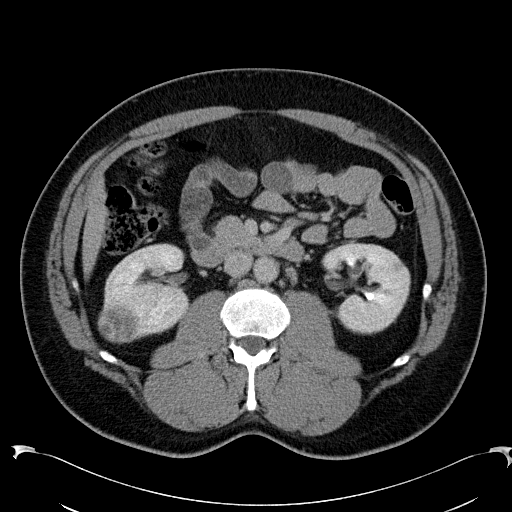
Picture 1: Contrast-enhanced CT, axial slice, soft-tissue window (W 350, L 50).
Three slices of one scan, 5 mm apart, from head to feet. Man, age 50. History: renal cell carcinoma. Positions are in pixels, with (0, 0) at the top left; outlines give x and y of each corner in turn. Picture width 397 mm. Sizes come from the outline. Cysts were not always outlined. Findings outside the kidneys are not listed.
The picture shows a right renal mass, 36 × 33 mm; <outline>121 301 129 303 137 311 141 319 141 324 136 339 117 342 104 339 98 328 98 320 105 305</outline>. Right kidney: 78 mm in long axis; <outline>150 245 174 245 184 254 180 271 187 276 181 284 189 300 188 308 170 328 161 333 137 338 142 324 139 313 126 301 118 300 104 305 105 281 112 268 128 254</outline>. The left kidney is seen (76 × 68 mm); <outline>349 242 377 245 394 252 410 276 408 295 397 318 375 333 352 332 340 324 334 312 344 297 338 295 339 291 327 284 322 259 326 252</outline>.
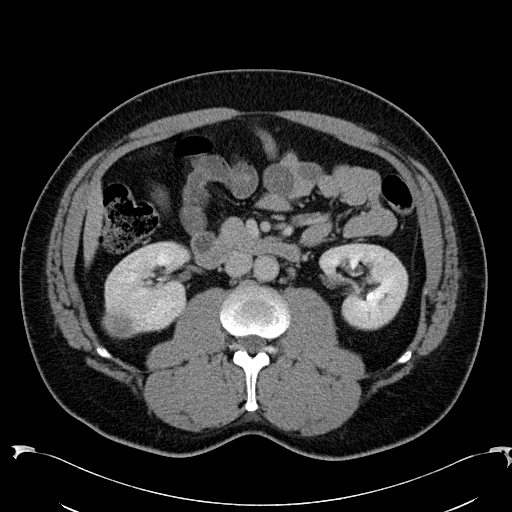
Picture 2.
The picture shows a right renal mass, 30 mm in long axis; <outline>118 306 128 307 132 312 137 320 137 328 135 334 131 337 126 338 118 338 109 336 104 330 102 324 104 313 106 309</outline>. The picture shows the right kidney, 80 × 63 mm; <outline>172 241 183 245 191 253 189 263 190 277 183 282 185 308 173 322 159 331 136 334 138 320 128 307 119 305 105 310 104 282 123 257 153 243</outline>. The picture shows the left kidney, 75 mm in long axis; <outline>363 243 380 246 394 253 406 271 407 287 393 319 372 330 350 326 341 313 345 297 342 293 346 286 333 287 327 283 319 265 322 252 345 244</outline>.
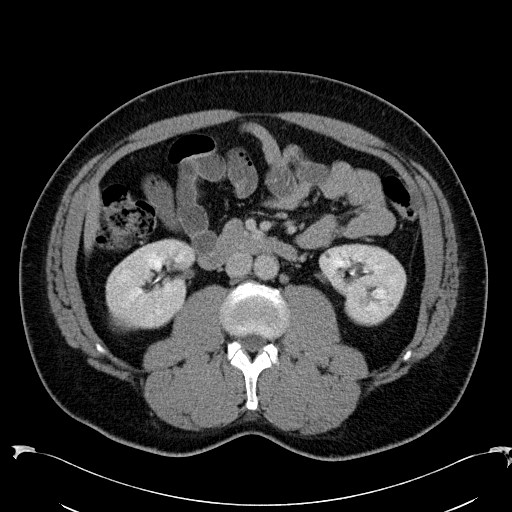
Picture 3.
The picture shows the edge of the right renal mass, 21 mm in long axis; <outline>111 313 121 314 129 318 132 323 132 329 124 332 117 331 112 329 112 326 110 323 109 315</outline>. Right kidney: 82 × 60 mm; <outline>175 239 186 243 194 254 192 274 186 281 183 305 169 322 157 328 134 329 129 318 121 313 109 313 105 300 105 283 117 263 149 243</outline>. The picture shows the left kidney, 73 × 61 mm; <outline>345 244 363 244 379 247 395 255 406 278 397 309 375 325 361 325 351 320 344 310 344 297 321 272 318 261 323 252</outline>.